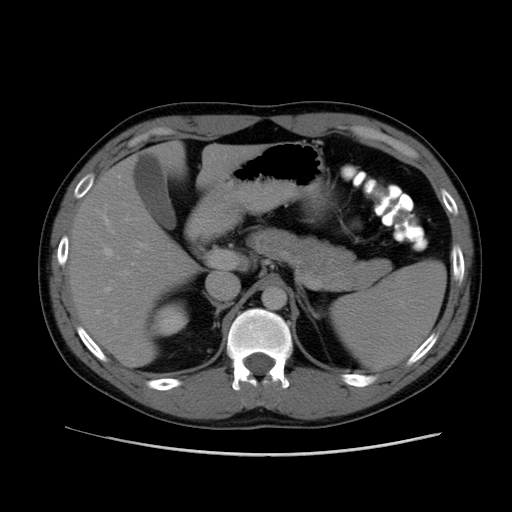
Picture 1: Axial slice of a contrast-enhanced CT, soft-tissue window (W 450, L 110).
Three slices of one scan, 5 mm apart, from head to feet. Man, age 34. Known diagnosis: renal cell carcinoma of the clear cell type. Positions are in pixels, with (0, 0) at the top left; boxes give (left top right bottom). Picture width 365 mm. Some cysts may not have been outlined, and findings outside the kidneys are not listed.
[{"finding": "right kidney", "details": "30 mm in long axis, about 115 HU", "box": "(150 302 188 337)"}]
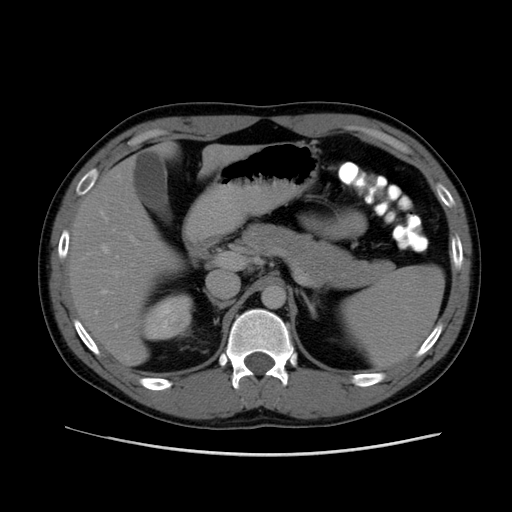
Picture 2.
[{"finding": "right kidney", "details": "45 × 32 mm, about 130 HU", "box": "(141 292 193 341)"}, {"finding": "edge of the mass in the upper pole of the right kidney", "details": "5 mm in long axis", "box": "(185 329 189 335)"}]
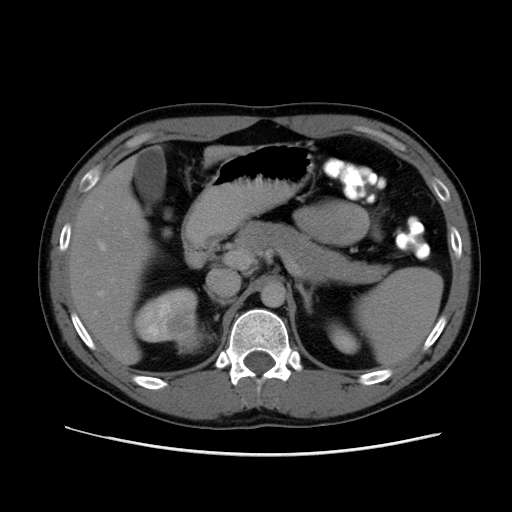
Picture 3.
[{"finding": "right kidney", "details": "52 mm in long axis, averaging 145 HU", "box": "(134 287 197 342)"}, {"finding": "mass in the upper pole of the right kidney", "details": "32 mm in long axis, mean 85 HU", "box": "(167 311 207 354)"}, {"finding": "left kidney", "details": "29 × 16 mm", "box": "(326 322 359 354)"}]